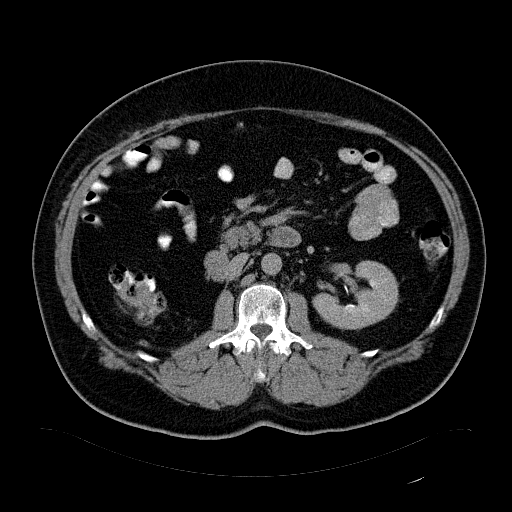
Picture 1: Delayed-phase CT, axial slice, soft-tissue window (W 360, L 60).
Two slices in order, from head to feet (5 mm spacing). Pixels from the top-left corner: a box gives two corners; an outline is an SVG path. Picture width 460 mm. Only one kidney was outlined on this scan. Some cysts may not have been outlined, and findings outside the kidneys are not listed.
Left kidney (part 1 of 2): box x1=325 y1=285 x2=336 y2=293. Left kidney (part 2 of 2): 79 × 57 mm, averaging 85 HU; outline M362 261H376L391 271L397 283L396 305L385 318L359 329H343L331 325L321 318L312 303L313 296L324 292L337 295L341 304H356L353 294H347L342 276L354 271Z.
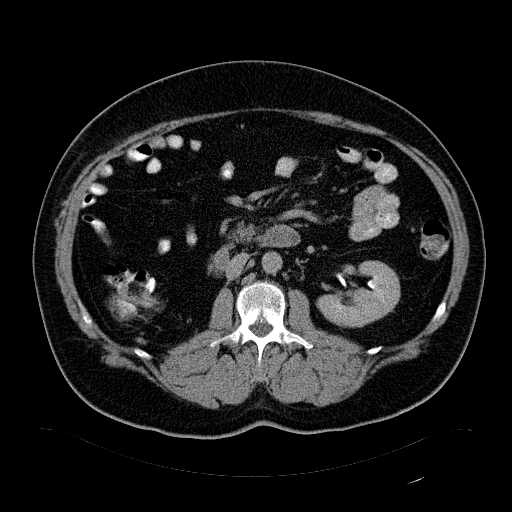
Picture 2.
The left kidney (part 1 of 2) is seen (10 × 6 mm); box x1=339 y1=277 x2=346 y2=287. The picture shows the left kidney (part 2 of 2), 78 × 52 mm, about 85 HU; outline M364 261H380L395 271L400 287L399 299L386 315L365 325H337L327 320L316 305L319 296L334 293L327 289L328 286L345 292L355 288L350 281L358 286L370 289L367 284L370 277L346 276Z.